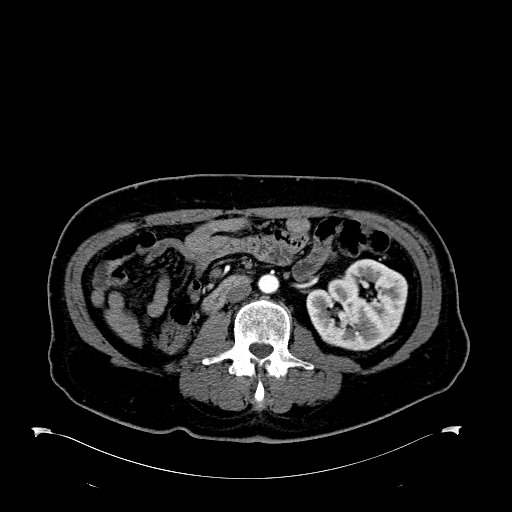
Picture 1: Contrast-enhanced CT (arterial phase), axial slice, soft-tissue window (W 300, L 70).
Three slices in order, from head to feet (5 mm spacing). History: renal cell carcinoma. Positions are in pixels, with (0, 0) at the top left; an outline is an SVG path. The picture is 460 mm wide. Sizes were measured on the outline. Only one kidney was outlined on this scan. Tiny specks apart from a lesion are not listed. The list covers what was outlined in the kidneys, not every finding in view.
- Left kidney: 94 mm in long axis; outline M370 259L404 277L407 290L401 320L391 335L370 349L353 350L331 345L321 339L312 324L306 307V298L313 290L326 289L329 281L341 277L353 262Z
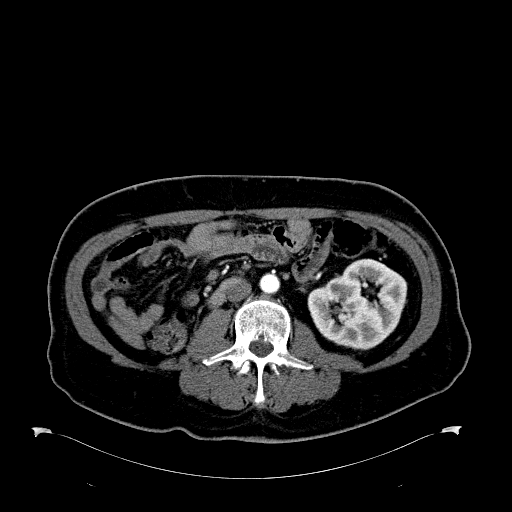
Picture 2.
- Left kidney: 92 mm in long axis; outline M370 259L396 271L406 282V298L394 330L375 346L362 349L337 344L326 339L316 328L307 305L308 296L311 291L341 275L352 262Z
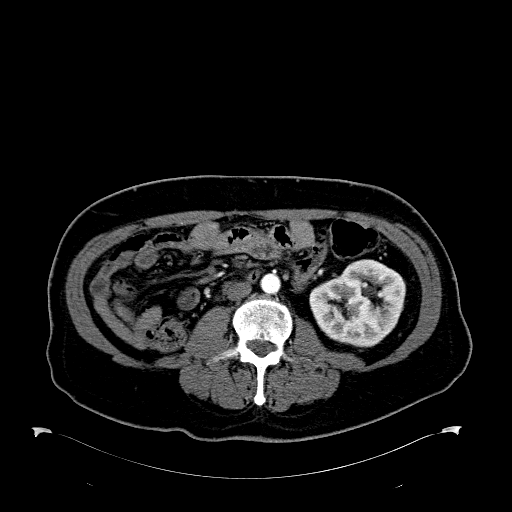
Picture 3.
- Left kidney: 88 mm in long axis; outline M360 260L377 261L396 271L405 284L403 303L396 324L381 341L371 346H355L326 335L317 324L309 301L311 291L316 286L341 275L347 265Z